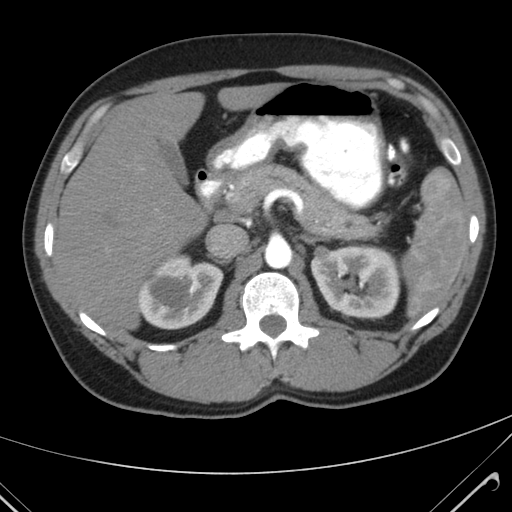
Picture 1: Contrast-enhanced CT (arterial phase), axial slice, soft-tissue window (W 400, L 40), mean of 3 thin slices.
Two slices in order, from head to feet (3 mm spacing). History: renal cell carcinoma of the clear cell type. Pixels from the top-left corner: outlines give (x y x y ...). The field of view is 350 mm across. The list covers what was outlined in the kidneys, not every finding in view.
Right kidney: outline (183 254 189 257 192 263 211 263 222 270 223 278 212 306 205 316 193 324 177 329 160 328 149 324 141 313 138 301 140 288 155 268 167 259). Left kidney: 65 × 51 mm; outline (345 247 382 249 394 260 398 281 396 302 391 312 379 317 357 317 337 311 328 305 320 292 310 263 314 258 325 260 329 258 330 250).
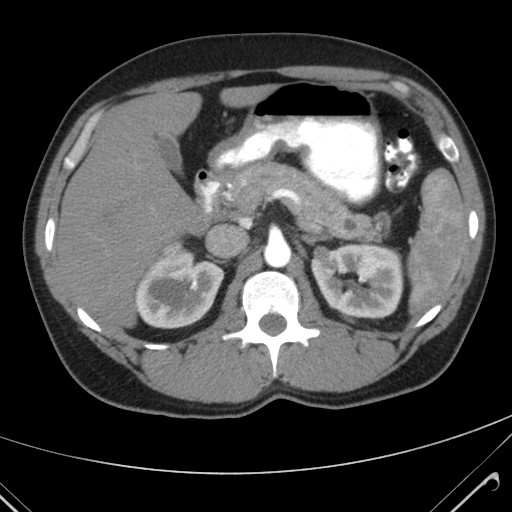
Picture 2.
The picture shows the outer part of the right renal mass, 16 × 12 mm; outline (174 241 179 241 184 249 176 259 163 257 162 255 163 248 170 242). Right kidney: 65 × 50 mm; outline (187 250 193 253 195 262 210 261 222 268 223 279 211 307 192 324 175 328 156 327 146 323 139 315 136 304 138 284 151 264 161 257 176 260). The left kidney is seen (66 × 54 mm); outline (348 245 373 245 395 251 401 263 402 291 394 311 382 317 358 317 344 314 331 307 315 279 312 269 312 259 325 262 330 257 330 250).